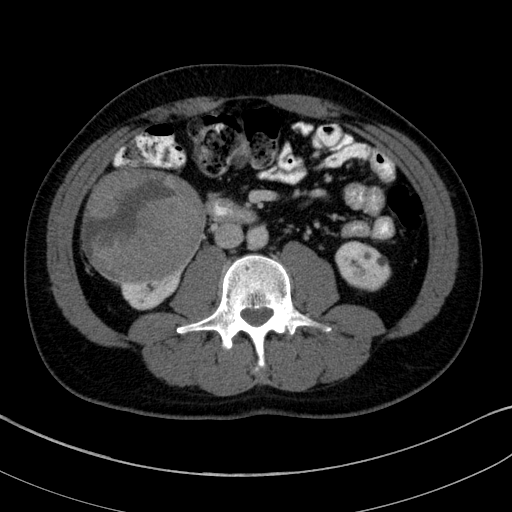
Picture 1: Contrast-enhanced CT (venous phase), axial slice, soft-tissue window (W 450, L 110), mean of 3 thin slices.
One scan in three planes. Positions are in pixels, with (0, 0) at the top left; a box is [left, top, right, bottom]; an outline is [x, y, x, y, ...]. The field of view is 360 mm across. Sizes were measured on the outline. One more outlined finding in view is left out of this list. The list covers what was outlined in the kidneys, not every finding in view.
Tumor in the right kidney: 91 mm in long axis, mean 70 HU; outline [117, 170, 152, 170, 175, 175, 189, 183, 201, 200, 205, 222, 203, 237, 186, 266, 158, 282, 117, 284, 91, 266, 81, 246, 81, 227, 87, 199, 102, 176]. Right kidney: about 165 HU; outline [185, 267, 176, 290, 153, 308, 131, 307, 124, 300, 118, 285, 158, 283]. The picture shows the left kidney, 41 × 30 mm, about 160 HU; outline [355, 241, 373, 247, 382, 254, 375, 262, 381, 267, 387, 262, 389, 275, 383, 286, 369, 290, 348, 283, 341, 275, 335, 259, 340, 245]. The picture shows a cyst in the lower pole of the left kidney (no. 1), 6 × 5 mm; box [364, 252, 370, 259]. The picture shows a cyst in the lower pole of the left kidney (no. 2), 8 × 8 mm, about 15 HU; box [376, 256, 387, 266].
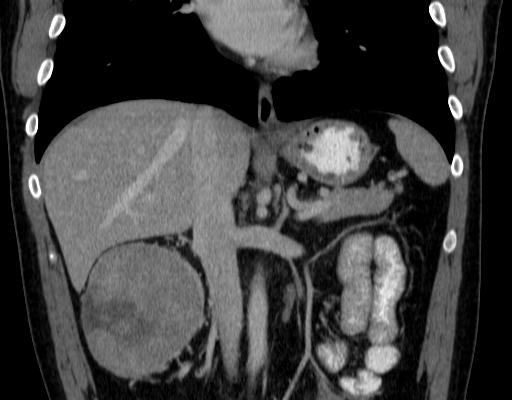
Picture 2: Contrast-enhanced CT (venous phase), coronal reformat, soft-tissue window (W 450, L 110).
Tumor in the right kidney: 98 × 88 mm, mean 75 HU; outline [125, 243, 155, 243, 161, 248, 178, 252, 197, 273, 204, 292, 203, 321, 188, 345, 158, 371, 143, 379, 125, 378, 114, 375, 105, 367, 100, 366, 88, 348, 81, 321, 81, 295, 94, 266, 104, 252].
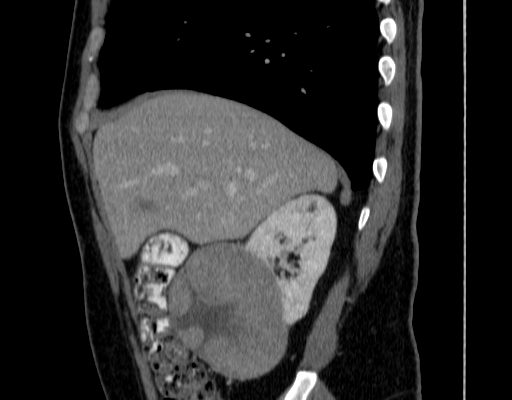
Picture 3: Sagittal reformat of a contrast-enhanced CT (venous phase), soft-tissue window (W 450, L 110).
The picture shows a tumor in the right kidney, 101 mm in long axis, averaging 70 HU; outline [209, 243, 243, 243, 247, 250, 254, 252, 266, 261, 284, 295, 283, 318, 288, 330, 285, 352, 270, 371, 257, 378, 230, 379, 213, 371, 208, 363, 183, 345, 175, 331, 170, 314, 168, 291, 192, 252]. The picture shows the right kidney, mean 160 HU; outline [316, 194, 323, 196, 333, 206, 337, 219, 336, 233, 326, 267, 313, 290, 306, 314, 288, 328, 284, 318, 285, 295, 272, 270, 265, 260, 247, 250, 244, 243, 259, 222, 279, 205, 297, 196].
In three dimensions the tumor in the right kidney is 92 × 86 × 98 mm (long axis, short axis, height), with a volume near 360 mL. Its size fits the recorded stage, pT2.
Tissue diagnosis of the tumor in the right kidney: chromophobe renal cell carcinoma.